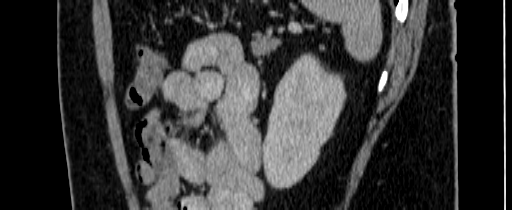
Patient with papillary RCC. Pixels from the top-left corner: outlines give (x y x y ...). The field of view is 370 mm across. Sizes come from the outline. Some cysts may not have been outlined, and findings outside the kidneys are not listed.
- Left kidney: 101 mm in long axis, averaging 95 HU; outline (309 53 327 71 339 75 346 95 332 134 323 144 316 161 299 181 279 189 268 181 264 167 263 147 276 88 283 75 301 55)
Contrast-enhanced CT, sagittal reformat, soft-tissue window (W 350, L 50).